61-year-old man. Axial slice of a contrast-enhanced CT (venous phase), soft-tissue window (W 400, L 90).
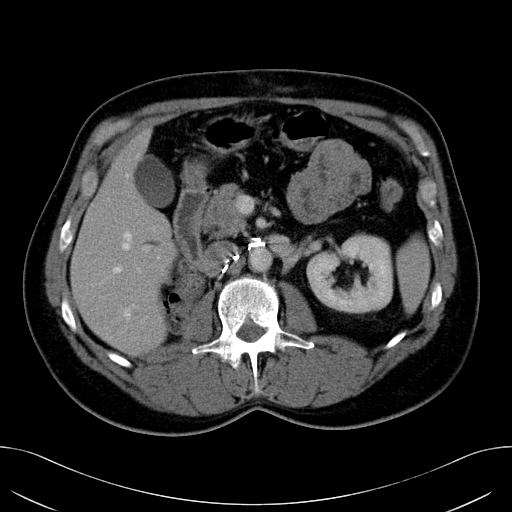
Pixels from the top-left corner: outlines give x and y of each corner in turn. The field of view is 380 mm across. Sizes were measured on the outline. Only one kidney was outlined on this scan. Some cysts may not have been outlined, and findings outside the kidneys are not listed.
FINDINGS: Left kidney: 68 mm in long axis; <outline>361 232 383 238 390 248 393 271 392 295 385 307 363 313 349 313 328 307 315 297 306 275 306 266 312 255 330 249 333 245 340 247 345 239</outline>.